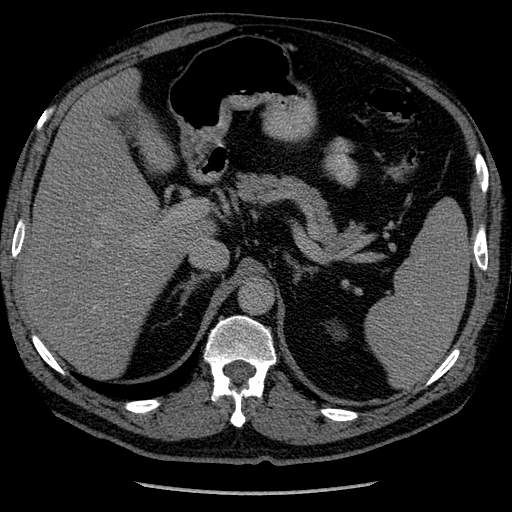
Picture 1: Axial slice of a contrast-enhanced CT (delayed phase), soft-tissue window (W 450, L 110).
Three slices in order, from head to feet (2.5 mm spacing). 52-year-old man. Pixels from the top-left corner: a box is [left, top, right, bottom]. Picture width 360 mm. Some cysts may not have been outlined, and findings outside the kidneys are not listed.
Outer part of the cyst in the upper pole of the left kidney: 15 × 10 mm; box [328, 322, 346, 339].
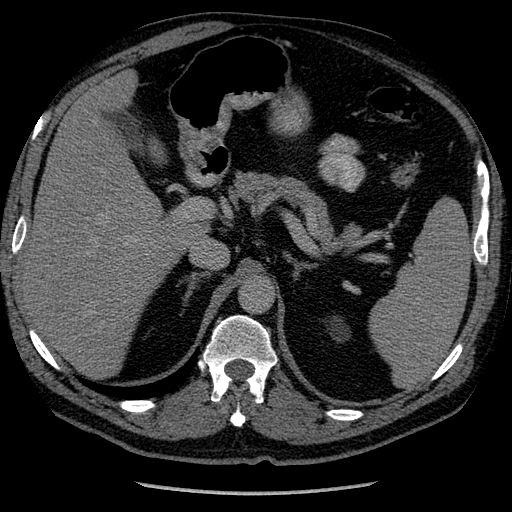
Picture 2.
The picture shows a cyst in the upper pole of the left kidney, 20 × 14 mm; box [326, 316, 350, 341].
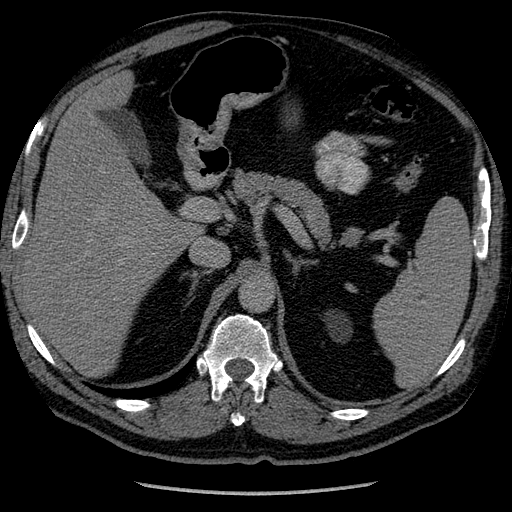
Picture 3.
The picture shows a cyst in the upper pole of the left kidney, 26 mm in long axis; box [323, 309, 352, 342].